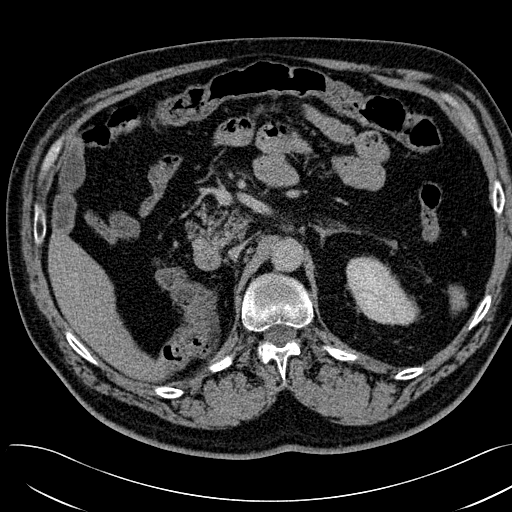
Picture 1: Axial slice of a delayed-phase CT, soft-tissue window.
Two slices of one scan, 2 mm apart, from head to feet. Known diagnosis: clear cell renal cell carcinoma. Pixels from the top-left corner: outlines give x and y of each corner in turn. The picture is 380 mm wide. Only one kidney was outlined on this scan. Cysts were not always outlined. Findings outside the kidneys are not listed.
The picture shows the left kidney, 66 × 37 mm; <outline>372 257 388 267 418 308 416 319 407 324 382 323 360 311 348 286 346 270 350 260</outline>.
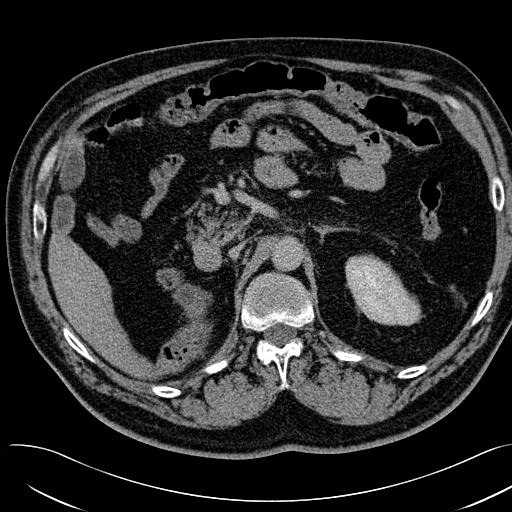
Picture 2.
The left kidney is seen (70 × 39 mm); <outline>371 255 389 264 407 291 417 299 422 315 418 321 407 325 385 324 370 319 359 311 347 285 345 268 348 258</outline>.